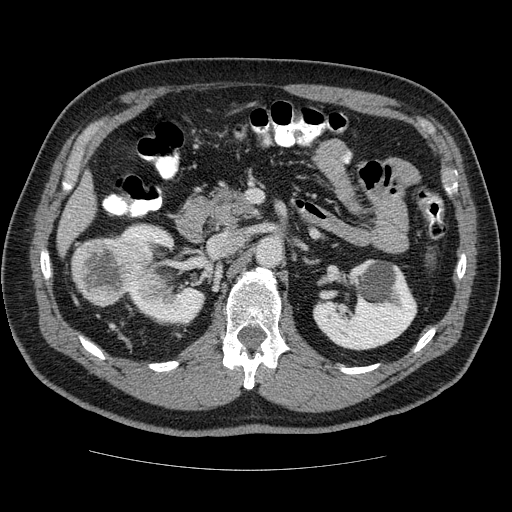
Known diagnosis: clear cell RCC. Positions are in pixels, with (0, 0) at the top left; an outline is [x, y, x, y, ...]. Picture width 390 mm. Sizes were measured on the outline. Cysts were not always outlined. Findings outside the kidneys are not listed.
The picture shows a right renal mass, 72 mm in long axis, about 100 HU; outline [117, 235, 143, 241, 151, 251, 152, 266, 161, 283, 156, 295, 147, 299, 136, 293, 125, 293, 115, 302, 103, 306, 98, 306, 84, 297, 72, 277, 71, 260, 77, 246, 89, 239]. The picture shows the right kidney, outline [152, 224, 166, 230, 172, 238, 172, 249, 160, 247, 159, 250, 163, 253, 163, 257, 172, 260, 174, 266, 160, 269, 172, 275, 174, 290, 180, 285, 190, 284, 205, 297, 201, 310, 190, 322, 184, 324, 160, 322, 141, 312, 128, 294, 136, 294, 147, 300, 157, 294, 162, 283, 153, 266, 148, 245, 143, 240, 121, 234, 129, 226]. The picture shows the left kidney, mean 160 HU; outline [368, 260, 375, 260, 359, 276, 356, 290, 370, 301, 382, 300, 391, 292, 396, 282, 393, 265, 395, 265, 402, 273, 415, 301, 415, 315, 407, 328, 394, 339, 370, 349, 350, 349, 332, 342, 314, 320, 314, 304, 325, 292, 334, 291, 336, 294, 332, 300, 344, 305, 350, 312, 353, 311, 357, 295, 354, 287, 348, 284, 348, 277, 353, 267]. Cyst in the middle part of the left kidney: 34 mm in long axis, averaging 15 HU; outline [375, 261, 383, 261, 392, 264, 395, 275, 395, 282, 391, 292, 384, 298, 377, 300, 368, 299, 364, 297, 357, 290, 359, 277, 369, 265].
Axial slice of a venous-phase CT, soft-tissue window (W 400, L 50).